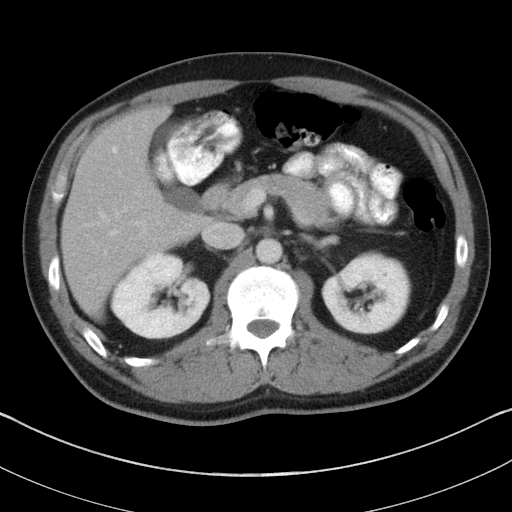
Picture 1: Venous-phase CT, axial slice, soft-tissue window (W 400, L 50).
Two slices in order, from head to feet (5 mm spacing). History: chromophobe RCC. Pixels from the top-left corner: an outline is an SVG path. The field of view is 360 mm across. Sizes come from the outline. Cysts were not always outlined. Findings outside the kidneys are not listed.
- Right kidney: 7.1 × 6.1 cm; outline M162 252L175 254L188 264L191 275L206 283L210 296L201 317L186 331L167 338H147L132 333L114 315L110 306L111 295L115 285L134 264L148 254Z
- Left kidney: 6.4 × 5.7 cm; outline M366 252H378L402 263L411 285L409 303L401 318L389 329L367 334L344 329L334 319L324 303L322 287L327 277L338 272L353 258Z
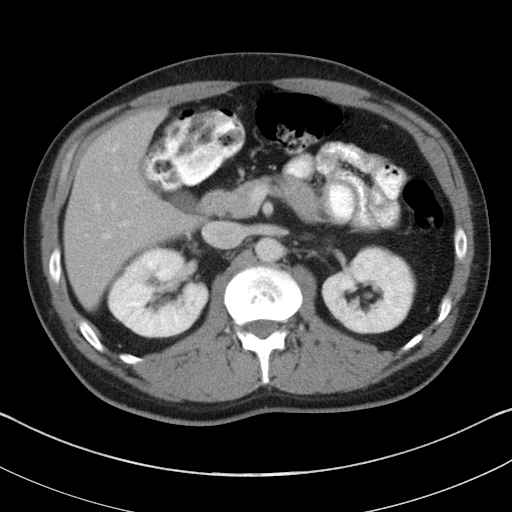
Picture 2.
- Right kidney: 7.2 × 6.4 cm; outline M168 247L185 257L194 276L206 286L208 299L201 314L187 331L173 336L149 338L134 333L113 317L107 295L114 280L133 257L150 248Z
- Left kidney: 6.7 × 6.2 cm, averaging 160 HU; outline M368 246L385 248L403 258L412 271L415 289L409 310L393 329L379 333H358L348 330L333 317L321 291L327 276L340 270L359 250Z